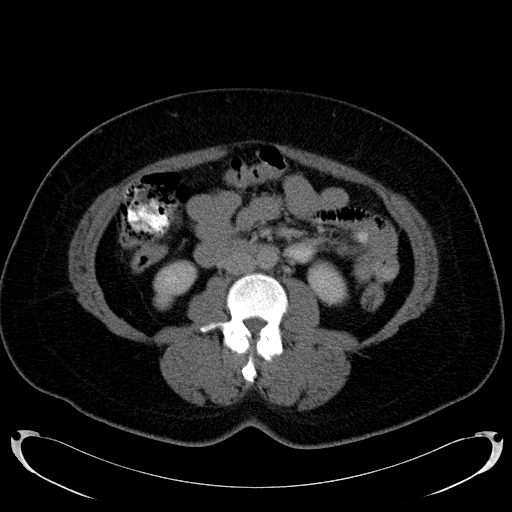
Picture 1: Axial slice of a contrast-enhanced CT, soft-tissue window (W 400, L 90).
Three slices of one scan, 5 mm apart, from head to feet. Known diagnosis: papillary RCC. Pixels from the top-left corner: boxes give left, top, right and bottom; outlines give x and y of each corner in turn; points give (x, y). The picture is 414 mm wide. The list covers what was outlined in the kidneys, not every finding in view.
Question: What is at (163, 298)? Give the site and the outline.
Answer: Right kidney, 48 mm in long axis, mean 100 HU; <outline>178 259 194 263 198 269 198 275 191 287 185 293 175 298 171 308 165 310 156 309 152 300 154 291 152 283 160 267</outline>.
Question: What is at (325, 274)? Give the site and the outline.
Answer: Left kidney, 42 × 27 mm, about 100 HU; <outline>323 260 332 263 344 278 349 296 341 305 327 305 318 300 309 286 306 276 308 268 314 261</outline>.
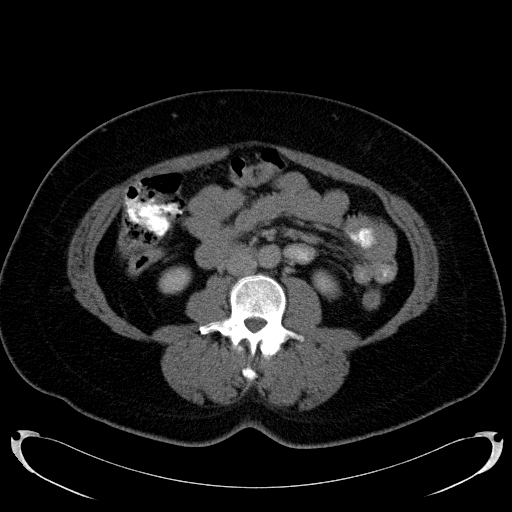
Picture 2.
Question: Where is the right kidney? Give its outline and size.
Answer: <outline>175 265 183 265 190 268 191 278 185 288 174 294 165 294 160 291 158 282 163 270</outline>, 31 mm in long axis, about 85 HU.
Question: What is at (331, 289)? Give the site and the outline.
Answer: Left kidney, 29 × 18 mm, about 60 HU; <outline>323 269 335 277 338 282 340 292 337 298 329 300 314 288 312 281 314 271</outline>.
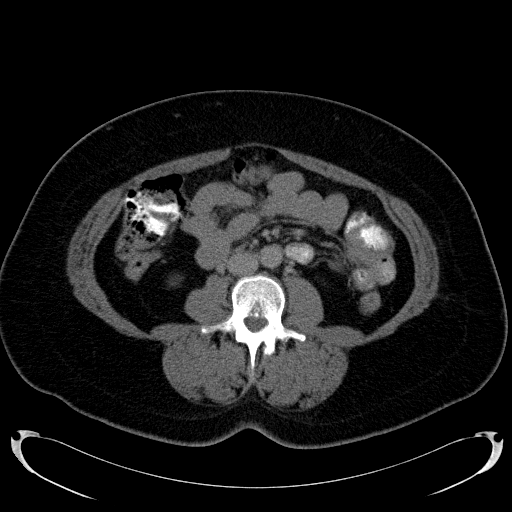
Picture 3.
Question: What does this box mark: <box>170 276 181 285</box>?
Answer: Right kidney, 11 mm in long axis, about −15 HU.